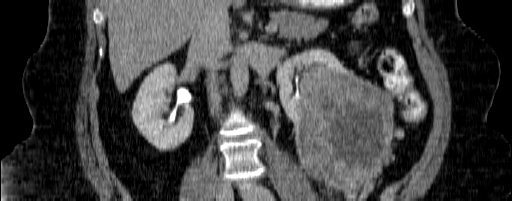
Coronal reformat of a delayed-phase CT, soft-tissue window (W 400, L 90).
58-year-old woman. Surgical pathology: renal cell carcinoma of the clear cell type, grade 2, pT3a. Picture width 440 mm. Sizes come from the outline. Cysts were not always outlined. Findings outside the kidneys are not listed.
Right kidney: 7.7 × 5.4 cm. The left kidney is seen. A tumor in the left kidney is seen (12.0 × 9.3 cm, averaging 65 HU).